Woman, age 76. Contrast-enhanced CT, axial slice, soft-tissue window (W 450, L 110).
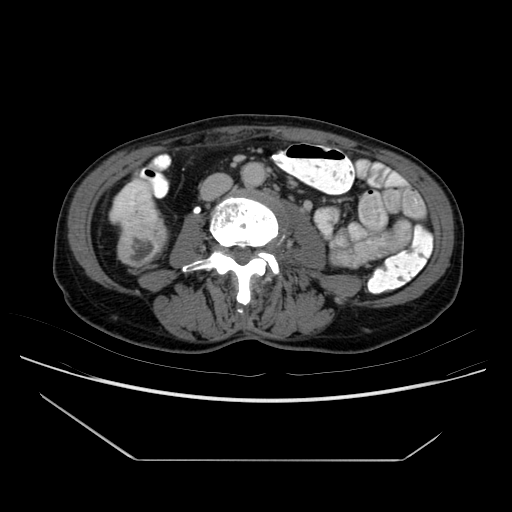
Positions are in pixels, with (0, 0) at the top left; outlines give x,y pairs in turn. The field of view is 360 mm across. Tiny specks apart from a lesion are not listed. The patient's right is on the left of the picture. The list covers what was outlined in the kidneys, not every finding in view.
- Right kidney: outline (141,180,146,183,163,221,159,219,135,223,119,236,117,226,109,219,113,197,127,182)
- Right renal mass: 42 mm in long axis; outline (159,219,163,221,169,231,169,238,160,256,152,261,148,267,136,268,117,259,117,243,125,230,141,222)
The right renal mass proved to be clear cell RCC.